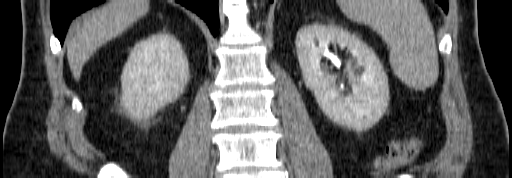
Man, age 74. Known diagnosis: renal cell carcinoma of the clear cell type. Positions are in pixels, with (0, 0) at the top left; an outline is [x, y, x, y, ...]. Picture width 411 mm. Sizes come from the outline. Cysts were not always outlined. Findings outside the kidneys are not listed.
| Finding | Details | Position |
|---|---|---|
| Right kidney | 79 × 54 mm | outline [166, 31, 174, 35, 181, 44, 188, 60, 190, 77, 175, 102, 160, 110, 147, 124, 136, 124, 120, 111, 121, 72, 136, 41] |
| Left kidney | 99 mm in long axis | outline [313, 22, 333, 22, 359, 35, 375, 50, 388, 78, 389, 101, 387, 111, 368, 130, 360, 133, 335, 124, 321, 111, 311, 91, 303, 80, 295, 51, 295, 37, 303, 25] |
Delayed-phase CT, coronal reformat, soft-tissue window.